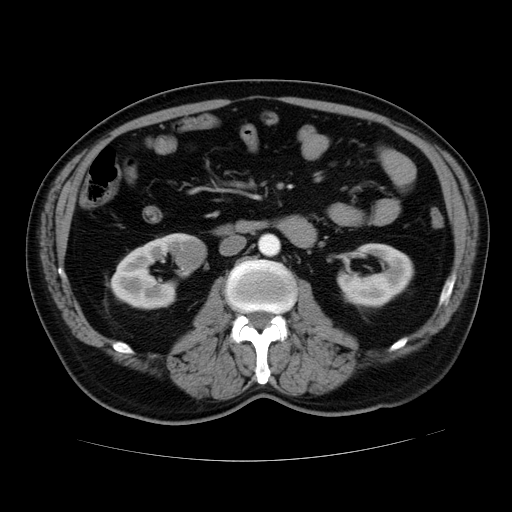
Picture 1: Contrast-enhanced CT, axial slice, soft-tissue window.
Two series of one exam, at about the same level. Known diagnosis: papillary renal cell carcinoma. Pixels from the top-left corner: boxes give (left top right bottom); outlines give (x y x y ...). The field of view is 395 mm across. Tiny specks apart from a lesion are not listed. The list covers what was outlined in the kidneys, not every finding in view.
The right kidney (part 1 of 2) is seen; outline (171 233 185 233 197 237 182 241 173 251 172 258 168 253 165 262 156 261 149 266 150 273 164 281 177 280 175 297 171 303 157 308 141 308 132 306 114 294 111 288 111 279 118 263 130 251). The right kidney (part 2 of 2) is seen; outline (178 268 192 271 188 276 182 278 175 271). The region outlined for the tumor in the lower pole of the right kidney is seen; outline (195 238 204 243 206 254 204 261 196 268 190 271 179 268 174 261 172 254 173 251 182 241). The picture shows the left kidney, 60 × 50 mm; outline (369 243 385 244 401 251 409 258 413 269 404 290 378 306 360 305 345 300 336 280 338 272 351 253).
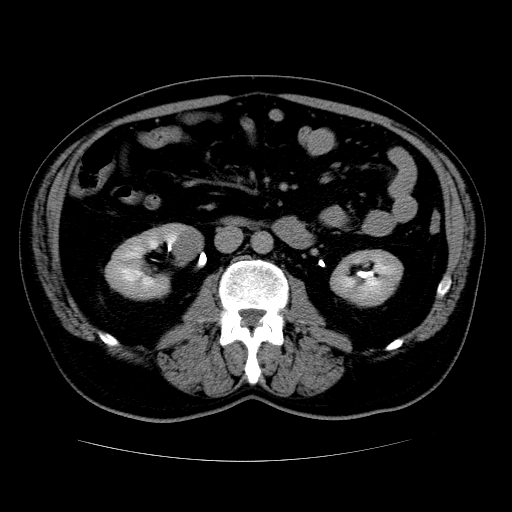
Picture 2: Delayed-phase CT, axial slice, soft-tissue window.
Right kidney (part 1 of 3): outline (168 223 190 226 175 234 171 244 172 254 167 253 164 243 160 247 160 252 153 250 144 257 146 261 157 266 157 272 171 272 170 291 165 296 136 300 123 296 110 287 105 279 104 269 113 252 123 240 152 227). The picture shows the right kidney (part 2 of 3), 5 × 2 mm; box (151 258 157 261). The picture shows the right kidney (part 3 of 3), outline (174 257 178 260 188 262 184 267 177 267 173 266 171 262). The region outlined for the tumor in the lower pole of the right kidney is seen; outline (186 227 192 227 202 234 203 238 203 247 192 260 189 261 178 260 173 255 172 244 175 235 178 231). The left kidney is seen (59 mm in long axis); outline (366 249 380 249 393 254 403 267 401 278 394 294 380 304 359 307 332 291 330 285 332 271 342 258).